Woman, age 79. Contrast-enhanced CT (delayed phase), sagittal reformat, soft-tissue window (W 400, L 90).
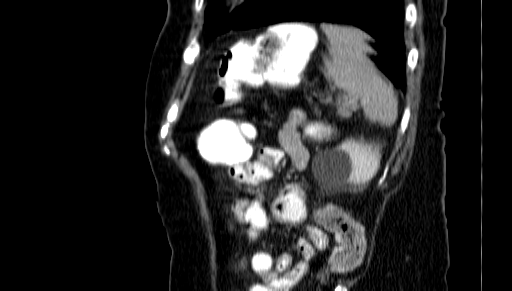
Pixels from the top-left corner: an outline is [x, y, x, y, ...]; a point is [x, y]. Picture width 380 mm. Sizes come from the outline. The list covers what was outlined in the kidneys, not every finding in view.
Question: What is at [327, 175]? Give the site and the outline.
Answer: Cyst in the left kidney, 36 × 30 mm, mean 15 HU; outline [340, 148, 349, 154, 352, 167, 351, 173, 342, 191, 324, 193, 313, 175, 313, 158, 317, 152, 322, 150].
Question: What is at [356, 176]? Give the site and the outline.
Answer: Left kidney, 37 mm in long axis, mean 165 HU; outline [347, 139, 361, 139, 368, 143, 376, 143, 380, 148, 377, 170, 371, 179, 363, 185, 349, 183, 353, 169, 349, 153, 338, 146].